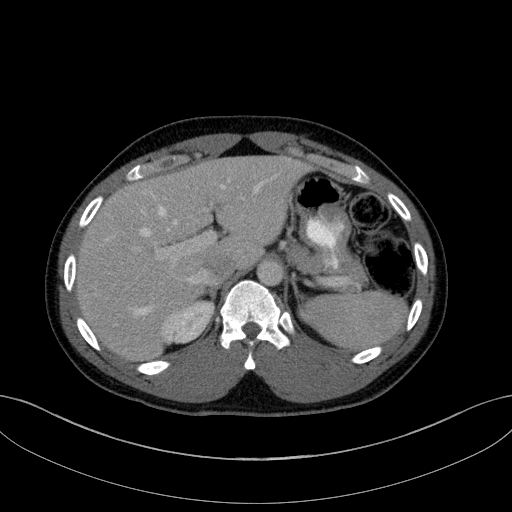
Picture 1: Venous-phase CT, axial slice, soft-tissue window (W 450, L 110), mean of 3 thin slices.
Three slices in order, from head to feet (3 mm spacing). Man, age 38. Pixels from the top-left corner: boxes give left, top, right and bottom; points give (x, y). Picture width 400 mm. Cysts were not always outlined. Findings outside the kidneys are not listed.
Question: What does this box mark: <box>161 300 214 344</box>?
Answer: Right kidney, 48 × 27 mm, averaging 180 HU.
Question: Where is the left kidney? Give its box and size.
Answer: <box>299 308 306 321</box>, 12 × 5 mm.
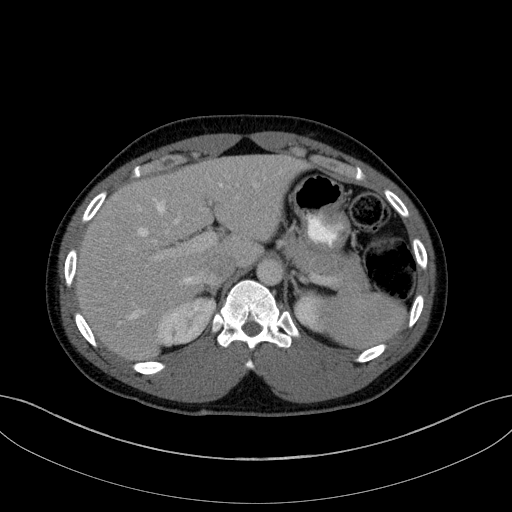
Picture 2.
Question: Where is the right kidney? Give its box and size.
Answer: <box>157 298 215 346</box>, 54 mm in long axis, averaging 175 HU.
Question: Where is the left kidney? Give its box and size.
Answer: <box>294 291 320 331</box>, 33 mm in long axis, mean 170 HU.
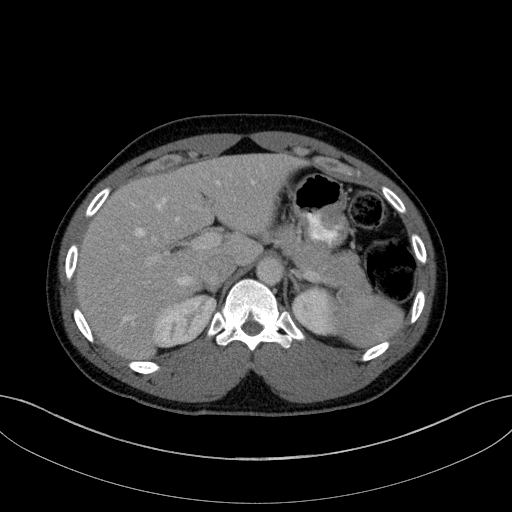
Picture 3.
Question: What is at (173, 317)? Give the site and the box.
Answer: Right kidney, 58 mm in long axis, about 175 HU; <box>154 295 215 347</box>.
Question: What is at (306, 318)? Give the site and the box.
Answer: Left kidney, 40 × 33 mm, mean 175 HU; <box>292 287 333 335</box>.